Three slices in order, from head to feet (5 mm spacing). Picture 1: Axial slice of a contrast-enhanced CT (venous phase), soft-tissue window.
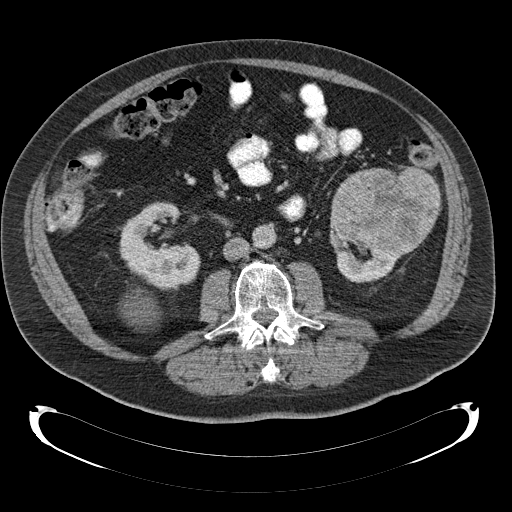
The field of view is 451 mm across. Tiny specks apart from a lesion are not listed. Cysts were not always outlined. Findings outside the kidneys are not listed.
FINDINGS:
1. The edge of the cyst in the right kidney is seen (42 mm in long axis).
2. The right kidney (part 1 of 2) is seen.
3. Right kidney (part 2 of 2).
4. Left kidney (part 1 of 2).
5. The picture shows the left kidney (part 2 of 2).
6. Tumor in the left kidney: 103 mm in long axis.
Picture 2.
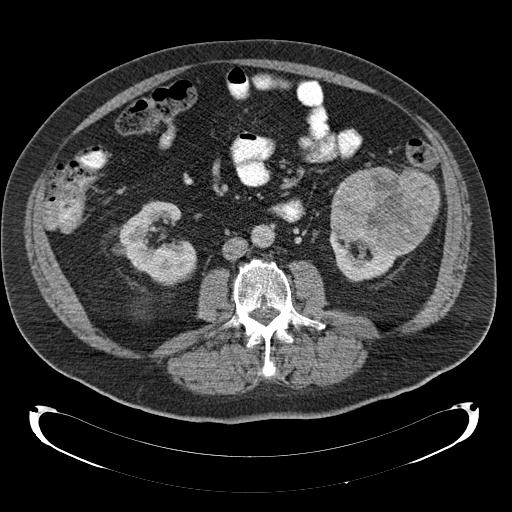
FINDINGS:
1. The picture shows the outer part of the cyst in the right kidney, 7 × 4 mm.
2. The right kidney is seen (77 mm in long axis).
3. Left kidney.
4. Tumor in the left kidney: 102 × 82 mm.
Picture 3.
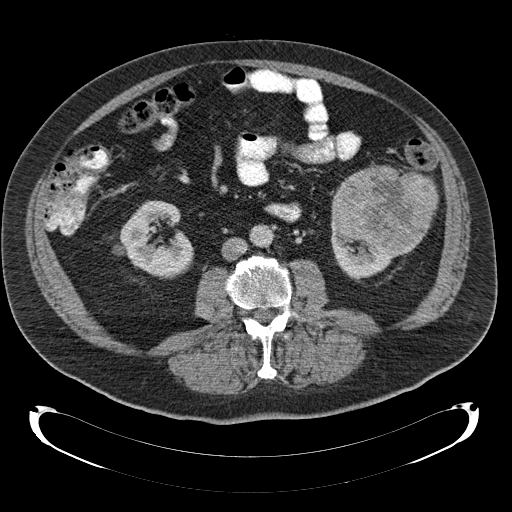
FINDINGS:
1. The picture shows the right kidney, 72 mm in long axis.
2. The picture shows the left kidney.
3. A tumor in the left kidney is seen (100 × 84 mm).
IMPRESSION: The tumor in the left kidney proved to be renal cell carcinoma of the clear cell type.